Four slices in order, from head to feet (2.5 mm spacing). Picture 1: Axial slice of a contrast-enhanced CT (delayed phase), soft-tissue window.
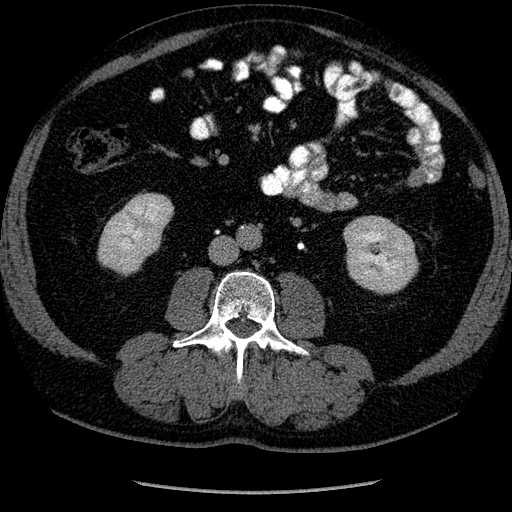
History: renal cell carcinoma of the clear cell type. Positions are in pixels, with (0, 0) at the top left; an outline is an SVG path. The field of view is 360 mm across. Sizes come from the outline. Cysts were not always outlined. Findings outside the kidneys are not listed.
Right kidney: 6.9 × 4.0 cm; outline M154 192L169 197L174 207L172 218L162 231L158 251L146 258L141 270L124 276L101 267L97 259L98 243L104 225L111 215L139 193Z. Left kidney: 6.1 × 5.1 cm; outline M360 216H382L404 229L414 243L419 264L418 271L410 283L395 293H375L357 285L348 273L347 246L342 235L343 230Z.
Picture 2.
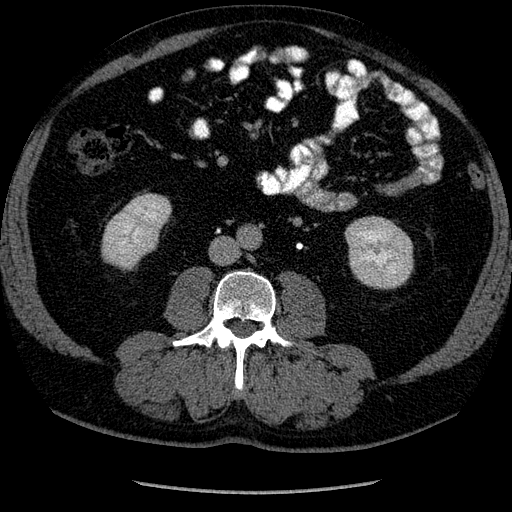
The picture shows the right kidney, 6.5 cm in long axis; outline M148 192L167 197L172 206L171 217L160 230L156 250L142 258L137 269L123 272L102 262L100 242L104 226L112 215L138 194Z. The picture shows the left kidney, 5.8 × 4.8 cm; outline M364 216H381L394 222L410 237L413 246L414 270L403 285L394 289H374L353 277L349 266V247L344 237V230L352 221Z.
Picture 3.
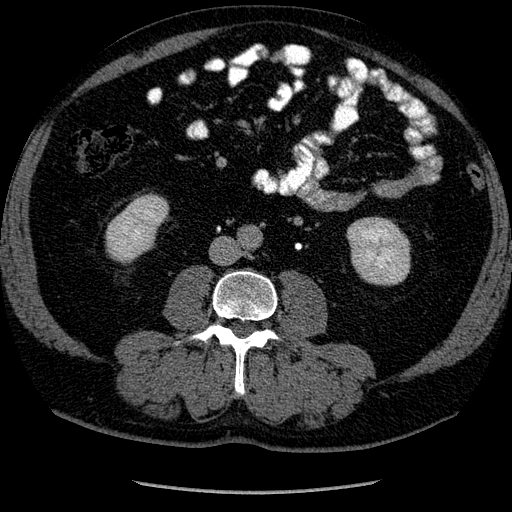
Right kidney: 5.7 cm in long axis; outline M153 193L163 197L169 205V211L157 229L155 246L128 265L109 258L104 246V236L114 215L136 196Z. Left kidney: 5.5 cm in long axis; outline M369 216H379L400 228L410 244V271L403 281L388 286L376 285L358 276L352 265L347 230L352 223Z.
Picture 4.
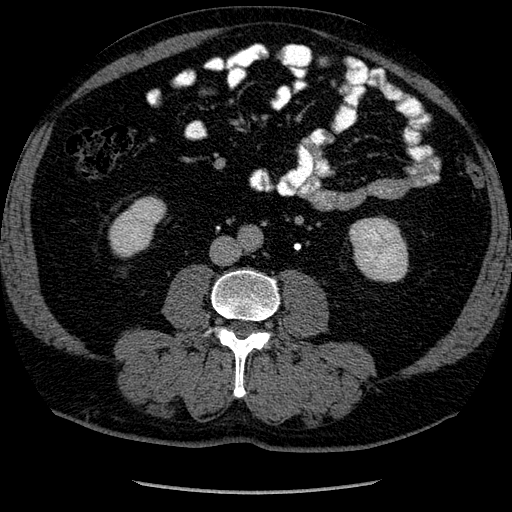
The picture shows the right kidney, 5.2 cm in long axis; outline M149 195L160 198L166 206L164 218L156 226L153 238L146 249L127 258L113 255L109 243L108 231L116 216L135 199Z. The picture shows the left kidney, 5.2 × 4.0 cm; outline M379 216L398 227L406 243L407 271L399 281L386 283L373 281L357 269L353 259V247L349 236L353 223Z.